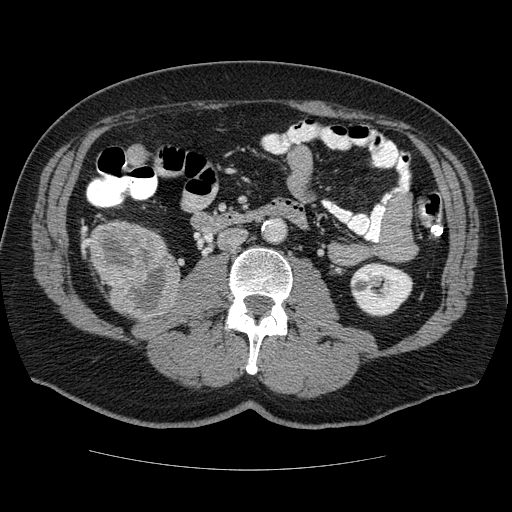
Picture 1: Contrast-enhanced CT (venous phase), axial slice, soft-tissue window (W 400, L 50).
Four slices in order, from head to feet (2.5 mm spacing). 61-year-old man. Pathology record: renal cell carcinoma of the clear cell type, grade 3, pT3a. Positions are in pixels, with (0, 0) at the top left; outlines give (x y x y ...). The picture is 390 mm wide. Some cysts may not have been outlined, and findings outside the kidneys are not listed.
Tumor in the right kidney: 8.6 × 6.0 cm, mean 80 HU; outline (120 220 140 224 159 234 173 257 180 275 175 302 166 313 147 320 138 320 118 312 111 306 108 300 110 288 101 282 90 261 90 235 98 224). The picture shows the left kidney, 4.7 cm in long axis; outline (378 263 402 270 411 278 412 288 409 295 389 314 378 316 366 313 357 305 352 295 352 276 366 264).
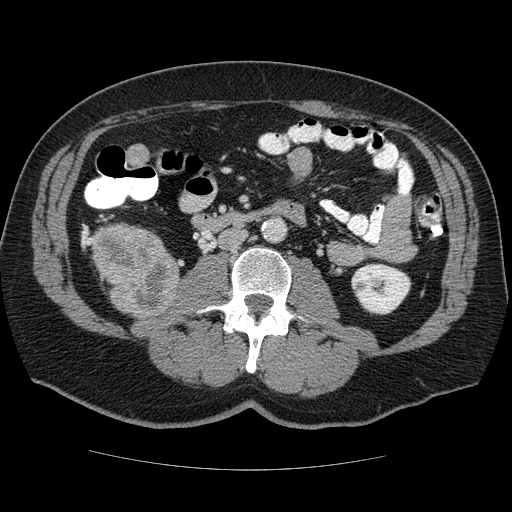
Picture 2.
A tumor in the right kidney is seen (8.2 × 5.9 cm, mean 85 HU); outline (124 223 152 231 159 236 178 269 174 299 163 312 138 318 114 307 109 298 111 286 100 278 92 258 92 237 98 227). The left kidney is seen (4.5 cm in long axis, about 165 HU); outline (368 264 381 264 395 268 409 278 409 290 401 303 391 311 382 314 370 312 360 304 352 288 352 276 359 268).
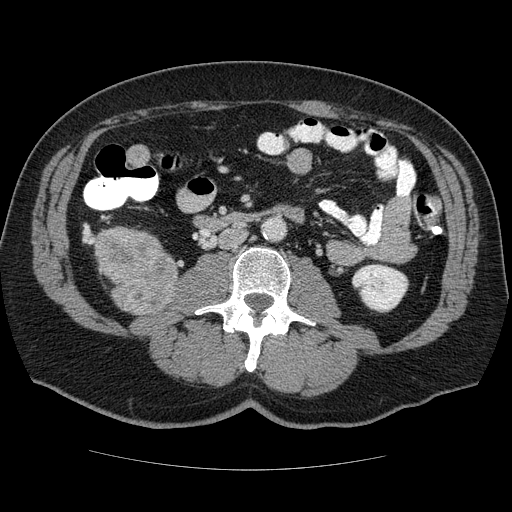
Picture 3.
Tumor in the right kidney: 7.8 cm in long axis, averaging 95 HU; outline (120 225 145 230 157 237 165 252 174 261 177 270 172 299 163 310 155 313 136 315 121 310 115 304 110 294 113 285 99 274 94 254 96 233 100 229). The picture shows the left kidney, 4.4 cm in long axis, mean 175 HU; outline (373 264 384 265 405 274 408 287 394 308 380 312 365 306 357 289 353 287 352 277 357 270).
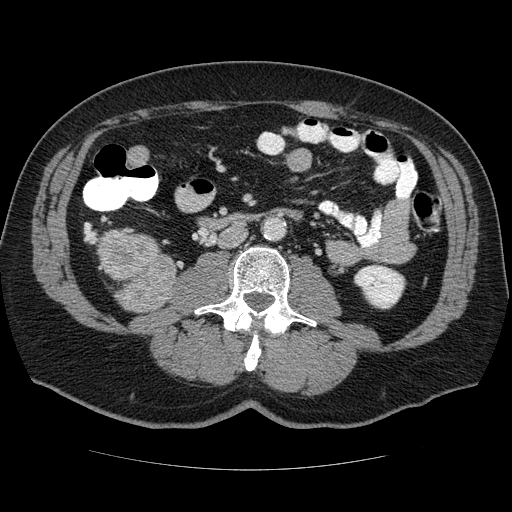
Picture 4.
Tumor in the right kidney: 7.3 cm in long axis, averaging 95 HU; outline (127 228 156 239 161 252 171 257 176 269 168 301 158 309 142 313 125 310 117 303 113 293 121 284 98 268 96 245 102 231). The left kidney is seen (4.1 cm in long axis, mean 170 HU); outline (370 265 378 265 390 268 402 274 405 278 406 285 397 303 385 309 376 308 369 305 363 297 360 288 355 286 353 282 355 274 360 269).